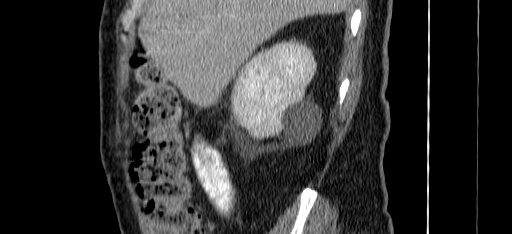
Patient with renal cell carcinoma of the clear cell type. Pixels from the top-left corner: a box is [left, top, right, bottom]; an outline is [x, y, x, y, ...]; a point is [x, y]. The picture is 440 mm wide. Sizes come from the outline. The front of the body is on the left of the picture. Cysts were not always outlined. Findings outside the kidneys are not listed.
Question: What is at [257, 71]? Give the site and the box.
Answer: Outer part of the cyst in the right kidney (no. 1), 5 × 4 mm; box [256, 70, 260, 74].
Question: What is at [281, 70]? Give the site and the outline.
Answer: Right kidney, 94 mm in long axis; outline [283, 40, 301, 40, 311, 49, 316, 64, 304, 97, 283, 110, 282, 129, 278, 135, 255, 139, 237, 123, 230, 111, 230, 94, 237, 75, 245, 63, 262, 49].
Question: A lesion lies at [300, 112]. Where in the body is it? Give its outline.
Answer: Cyst in the right kidney (no. 2), 44 mm in long axis; outline [305, 98, 311, 100, 321, 109, 319, 130, 310, 142, 300, 146, 289, 146, 282, 137, 281, 114, 292, 103].
Contrast-enhanced CT, sagittal reformat, soft-tissue window.